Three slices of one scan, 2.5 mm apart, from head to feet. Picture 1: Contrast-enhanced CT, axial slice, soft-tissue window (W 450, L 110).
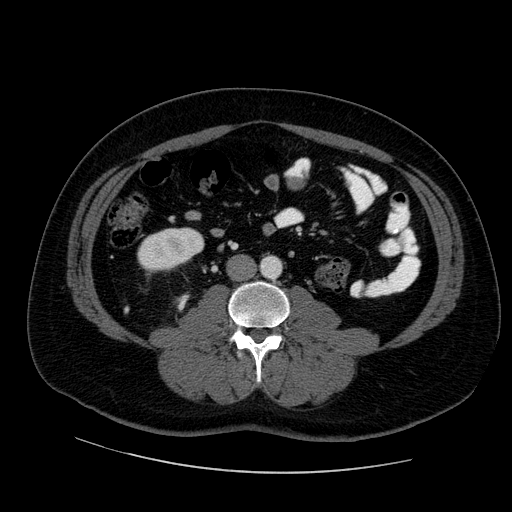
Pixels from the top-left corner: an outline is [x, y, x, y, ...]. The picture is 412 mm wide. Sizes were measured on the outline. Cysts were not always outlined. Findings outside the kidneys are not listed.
- Right kidney: 57 × 33 mm, averaging 185 HU; outline [168, 227, 190, 227, 201, 234, 204, 242, 202, 251, 185, 264, 170, 270, 154, 272, 145, 270, 137, 261, 136, 253, 145, 236]
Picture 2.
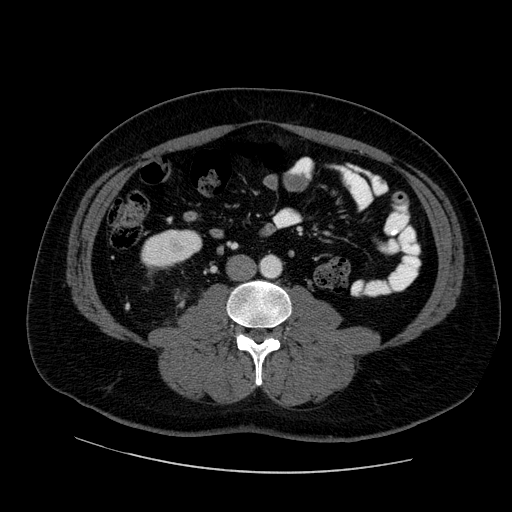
- Right kidney: 53 × 30 mm, averaging 185 HU; outline [191, 229, 200, 236, 202, 244, 199, 252, 171, 267, 145, 267, 140, 260, 144, 240, 164, 230]
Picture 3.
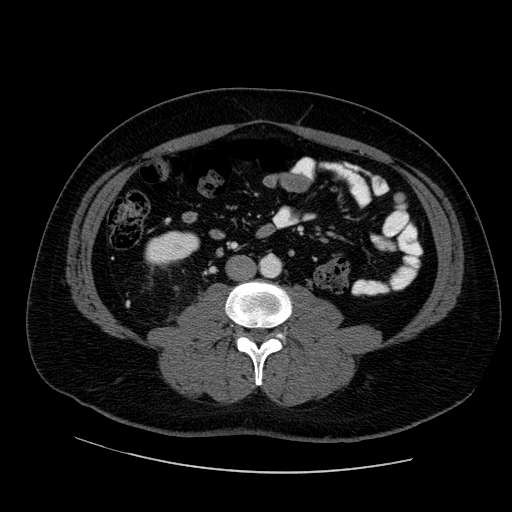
- Right kidney: 47 × 26 mm, averaging 180 HU; outline [168, 231, 187, 231, 198, 237, 198, 250, 181, 260, 158, 266, 147, 263, 144, 259, 144, 249, 148, 240]